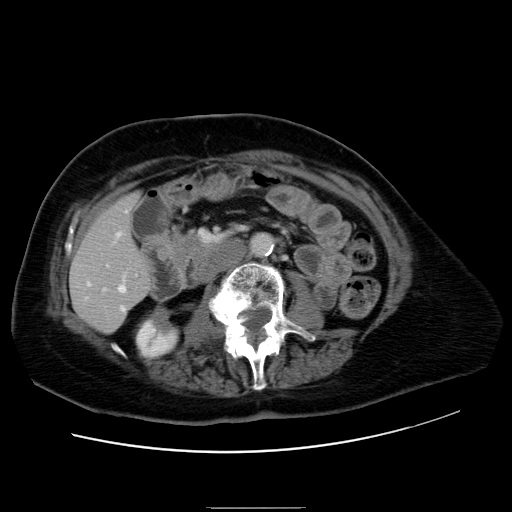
Picture 1: Venous-phase CT, axial slice, soft-tissue window (W 400, L 90).
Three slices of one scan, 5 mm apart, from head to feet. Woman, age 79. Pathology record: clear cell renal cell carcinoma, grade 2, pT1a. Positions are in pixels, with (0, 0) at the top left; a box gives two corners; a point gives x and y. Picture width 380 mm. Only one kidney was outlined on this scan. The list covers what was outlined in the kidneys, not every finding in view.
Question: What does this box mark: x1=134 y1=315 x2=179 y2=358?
Answer: Right kidney, 36 mm in long axis.
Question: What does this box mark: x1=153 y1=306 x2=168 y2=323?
Answer: Region outlined for the tumor in the lower pole of the right kidney.
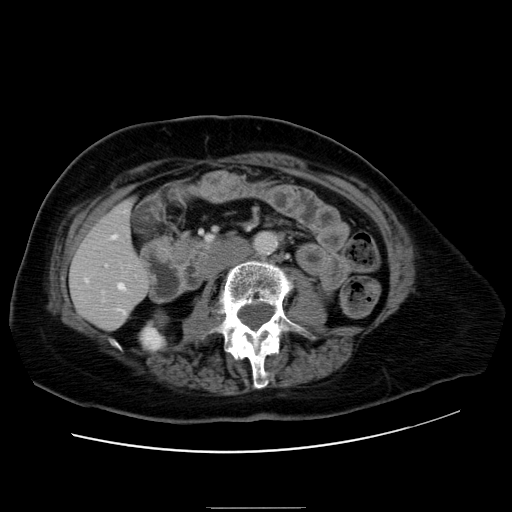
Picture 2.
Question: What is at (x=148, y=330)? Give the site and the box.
Answer: Right kidney, 25 mm in long axis; box x1=138 y1=320 x2=166 y2=353.
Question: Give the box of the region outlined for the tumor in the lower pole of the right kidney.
Answer: Box x1=155 y1=311 x2=167 y2=325.
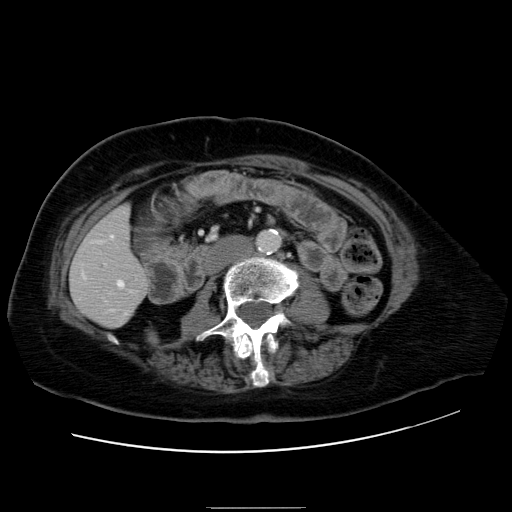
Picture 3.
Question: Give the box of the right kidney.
Answer: Box x1=147 y1=329 x2=159 y2=345, 13 × 10 mm, averaging 45 HU.